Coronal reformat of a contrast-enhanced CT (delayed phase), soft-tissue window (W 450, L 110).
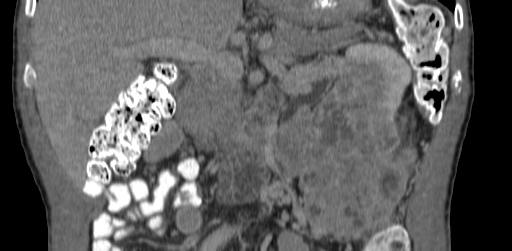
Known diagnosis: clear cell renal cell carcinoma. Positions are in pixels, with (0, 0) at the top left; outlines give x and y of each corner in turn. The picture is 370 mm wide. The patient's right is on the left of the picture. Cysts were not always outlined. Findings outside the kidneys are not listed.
Left renal mass: 12.9 cm in long axis, about 75 HU; <outline>314 68 346 76 381 73 389 97 390 105 396 113 395 121 399 132 405 135 417 152 414 172 407 183 407 193 396 204 392 222 360 240 332 240 326 235 311 229 304 214 298 180 288 176 282 171 276 157 274 139 279 125 295 113 300 104 314 106 318 103 321 95 331 84 312 82 311 87 308 87 308 80</outline>. The left kidney is seen (about 125 HU); <outline>355 43 383 43 401 53 409 66 411 76 401 105 395 111 390 105 381 73 358 75 331 73 321 68 322 64 332 57 342 56 347 47</outline>.